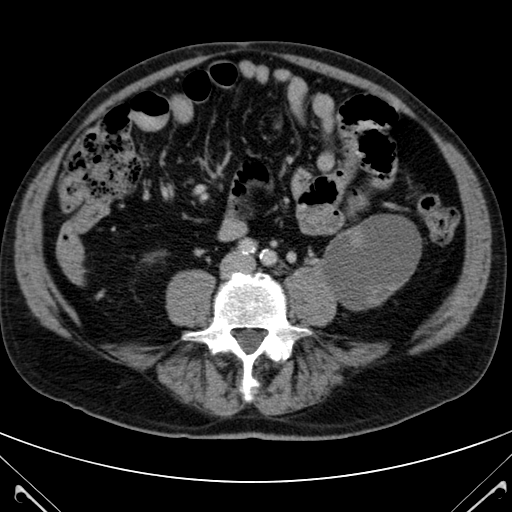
Picture 1: Contrast-enhanced CT (venous phase), axial slice, soft-tissue window (W 350, L 50).
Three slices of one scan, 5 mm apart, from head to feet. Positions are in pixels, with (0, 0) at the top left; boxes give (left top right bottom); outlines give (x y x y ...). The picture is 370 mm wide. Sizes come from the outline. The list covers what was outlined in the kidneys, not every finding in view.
- Right kidney: 0.8 × 0.6 cm; box (146 254 154 261)
- Mass in the left kidney: 7.8 cm in long axis; outline (387 214 406 218 415 226 421 246 417 263 408 280 375 306 356 310 348 308 337 301 327 286 321 269 322 259 330 241 339 232 370 216)
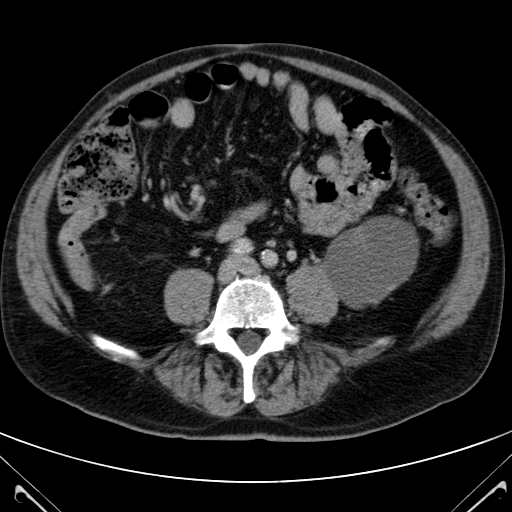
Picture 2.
- Mass in the left kidney: 7.5 × 5.7 cm; outline (390 216 411 223 417 238 418 253 414 269 408 279 375 304 367 303 355 308 341 301 332 289 323 267 331 241 341 232 374 217)
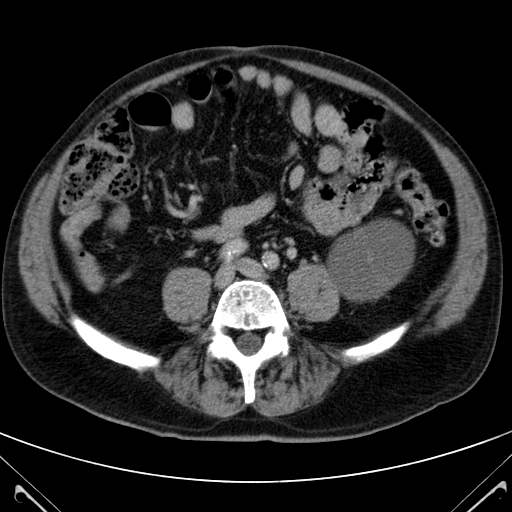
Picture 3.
- Mass in the left kidney: 6.9 × 5.3 cm; outline (379 219 391 219 402 223 410 230 414 241 412 266 405 277 375 300 357 302 340 295 326 264 336 239 357 227)
Pathology of the mass in the left kidney: papillary renal cell carcinoma.